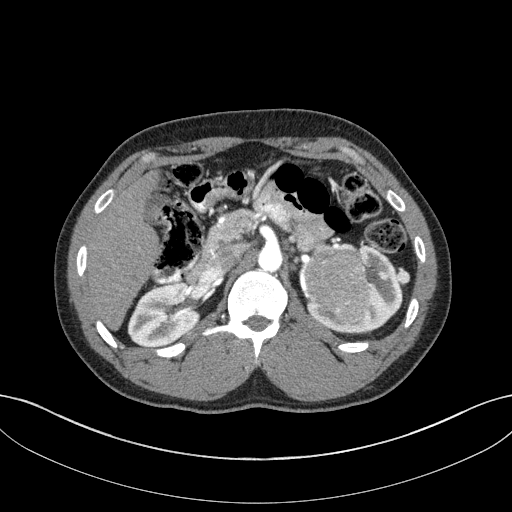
Picture 1: Axial slice of an arterial-phase CT, soft-tissue window.
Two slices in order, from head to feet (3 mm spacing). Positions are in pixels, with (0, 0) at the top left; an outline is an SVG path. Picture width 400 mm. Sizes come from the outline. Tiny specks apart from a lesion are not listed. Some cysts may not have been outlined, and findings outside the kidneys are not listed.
The right kidney is seen (61 mm in long axis); outline M177 283L186 284L189 291V303L199 315L197 323L165 345L152 347L133 342L128 326L138 300L157 287Z. A left renal mass is seen (63 × 52 mm); outline M326 247L347 248L360 256L369 291V300L361 318L343 322L308 299L303 290L301 271L317 250Z. The picture shows the left kidney, outline M347 246L372 247L386 255L396 270L402 298L396 312L380 326L359 333L336 331L315 320L308 311L305 295L325 312L343 323L354 322L363 316L370 299L366 271L358 252Z.
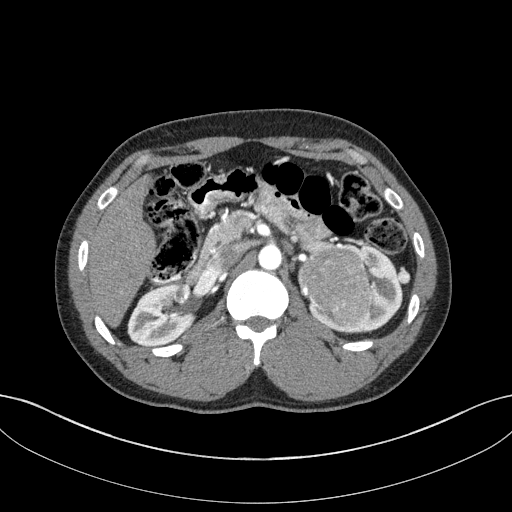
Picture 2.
The right kidney is seen (61 × 42 mm); outline M173 284L187 285L189 295L185 308L194 317L189 326L175 340L164 344L148 346L133 341L128 332V323L138 300L160 287Z. The picture shows a left renal mass, 66 × 51 mm; outline M326 245L347 248L356 252L366 272L370 302L365 315L355 323L338 322L307 299L299 279L301 265L312 253Z. The left kidney is seen; outline M371 246L386 255L396 269L402 299L394 316L370 331L336 330L319 321L309 308L311 301L342 324H355L365 316L371 301L369 278L359 255L347 247Z.
Pathology of the left renal mass: chromophobe renal cell carcinoma.